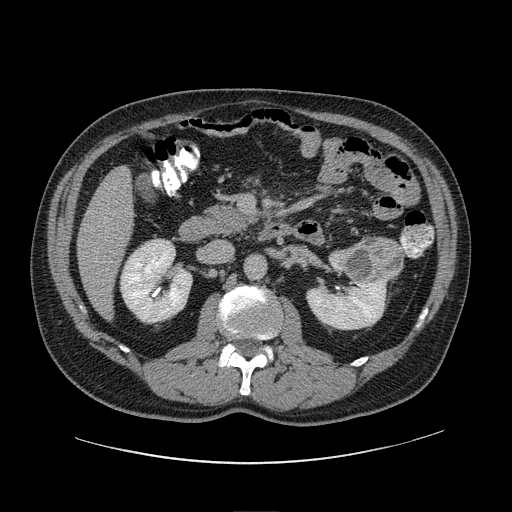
Picture 1: Delayed-phase CT, axial slice, soft-tissue window.
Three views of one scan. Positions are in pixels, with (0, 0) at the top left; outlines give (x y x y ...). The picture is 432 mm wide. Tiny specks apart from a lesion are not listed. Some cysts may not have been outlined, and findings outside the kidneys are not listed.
- Right kidney: 7.4 cm in long axis; outline (161 238 173 244 173 263 183 262 192 276 186 304 179 312 162 322 144 323 126 306 120 291 120 277 125 261 133 250 148 240)
- Left kidney (part 1 of 2): outline (355 244 343 264 346 275 344 273 338 275 335 272 324 272 321 265 323 263 328 263 328 256 330 252)
- Left kidney (part 2 of 2): 7.2 × 4.5 cm; outline (317 277 322 277 333 292 335 291 335 284 347 285 348 277 361 285 388 280 386 305 382 316 372 326 358 329 341 330 320 323 308 306 306 292 317 284)
- Tumor in the middle part of the left kidney: 5.3 cm in long axis; outline (365 236 393 239 403 250 402 270 384 281 356 283 346 274 344 264 354 245)
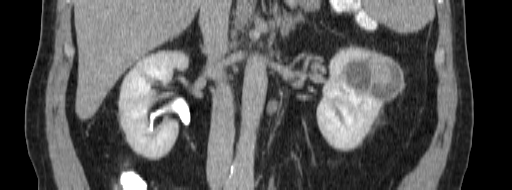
Picture 2: Contrast-enhanced CT (delayed phase), coronal reformat, soft-tissue window (W 400, L 50).
- Right kidney: 9.7 × 5.8 cm; outline (158 50 181 50 188 56 187 67 181 72 184 79 181 82 175 79 170 85 171 91 184 101 178 136 165 156 158 159 139 156 126 142 118 121 117 102 121 83 127 71 142 57)
- Left kidney: outline (355 45 371 52 364 58 352 58 346 63 345 82 356 95 365 95 383 103 362 144 352 150 336 150 328 144 319 129 316 108 322 96 321 80 329 75 330 60 340 48)
- Tumor in the middle part of the left kidney: 5.3 cm in long axis; outline (374 50 391 57 403 71 404 84 402 91 391 100 384 102 365 94 356 94 345 82 344 69 346 63 353 59 364 58)
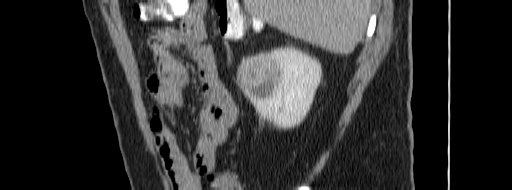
Picture 3: Sagittal reformat of a delayed-phase CT, soft-tissue window.
- Tumor in the middle part of the left kidney: 4.2 × 4.0 cm; outline (264 51 271 54 280 63 283 68 283 75 272 97 257 100 254 97 247 97 237 86 236 71 244 57 254 56)
- Left kidney: outline (293 45 318 59 322 68 322 78 306 117 298 126 281 130 260 118 248 99 262 101 274 94 283 79 284 68 266 51)
In three dimensions the tumor in the middle part of the left kidney is 5.3 × 4.1 cm across and 4.5 cm from top to bottom, with a volume near 44 mL.
The tumor in the middle part of the left kidney proved to be renal cell carcinoma of the clear cell type.